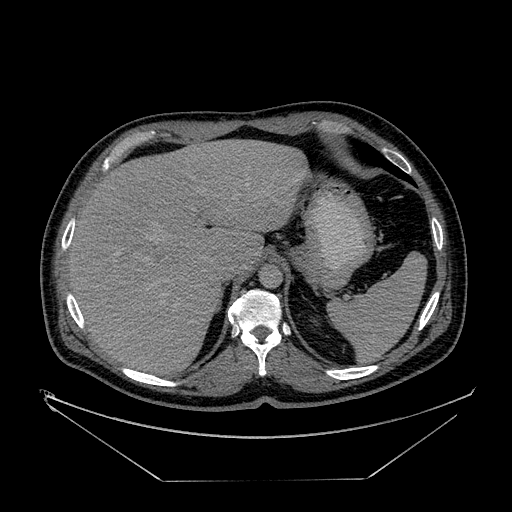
TECHNIQUE: Contrast-enhanced CT, axial slice, soft-tissue window.
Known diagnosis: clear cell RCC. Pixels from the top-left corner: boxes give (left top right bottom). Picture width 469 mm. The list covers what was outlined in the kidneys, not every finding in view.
FINDINGS: The picture shows a small part of the left kidney, box (313 319 316 322).